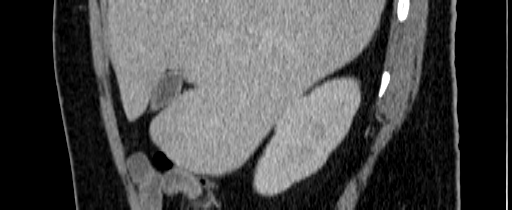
Sagittal reformat of a contrast-enhanced CT, soft-tissue window (W 350, L 50).
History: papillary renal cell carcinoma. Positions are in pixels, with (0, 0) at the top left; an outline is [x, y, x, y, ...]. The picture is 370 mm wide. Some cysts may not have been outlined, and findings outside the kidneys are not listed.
Right kidney: about 100 HU; outline [348, 77, 355, 80, 360, 95, 358, 107, 346, 135, 321, 167, 280, 192, 268, 195, 258, 192, 254, 183, 257, 166, 286, 108, 331, 80].